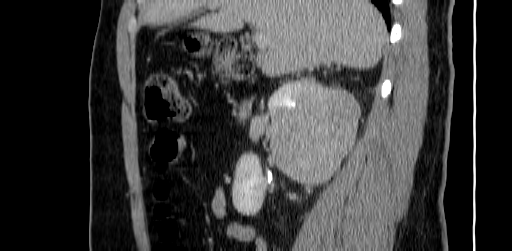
Delayed-phase CT, sagittal reformat, soft-tissue window (W 360, L 60).
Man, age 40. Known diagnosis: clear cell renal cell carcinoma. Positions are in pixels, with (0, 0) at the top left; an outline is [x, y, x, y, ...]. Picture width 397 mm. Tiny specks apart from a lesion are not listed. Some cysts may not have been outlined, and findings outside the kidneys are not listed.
The picture shows the right kidney, outline [283, 81, 292, 81, 289, 86, 279, 90, 269, 110, 268, 133, 270, 156, 275, 165, 271, 169, 275, 178, 275, 188, 272, 192, 267, 193, 256, 214, 242, 215, 234, 207, 231, 194, 236, 161, 244, 152, 251, 151, 264, 162, 268, 153, 260, 136, 268, 118, 269, 97]. Region outlined for the mass in the right kidney: outline [303, 77, 312, 77, 326, 87, 341, 87, 353, 94, 361, 110, 353, 148, 342, 160, 334, 176, 321, 186, 304, 186, 286, 176, 271, 155, 269, 127, 271, 106, 279, 90].